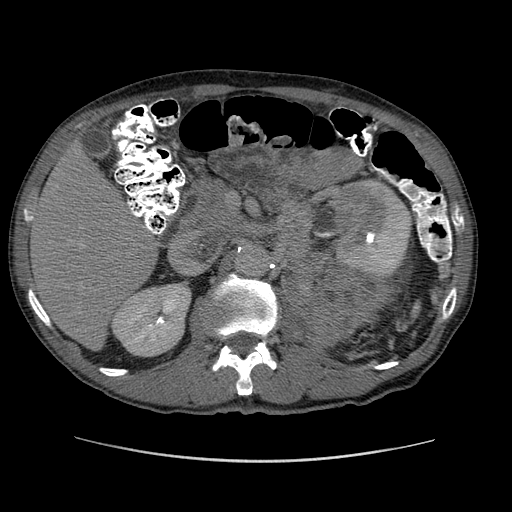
Axial slice of a delayed-phase CT, soft-tissue window (W 450, L 110).
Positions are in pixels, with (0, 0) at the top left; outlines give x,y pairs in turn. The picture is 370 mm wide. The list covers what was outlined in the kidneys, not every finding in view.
The right kidney is seen (64 × 48 mm, about 150 HU); outline (171,283,187,285,191,299,185,329,173,348,158,355,144,357,133,355,122,347,112,330,114,315,122,303,148,287). Left kidney (part 1 of 2): 13 × 7 mm; outline (331,188,339,188,337,194,329,201,327,201,325,198,325,191). The picture shows the left kidney (part 2 of 2), averaging 140 HU; outline (364,180,383,183,398,195,410,213,411,233,406,254,401,267,391,276,364,270,342,261,329,243,319,235,336,228,356,232,374,231,383,225,385,216,383,203,370,197,357,186,344,186,347,184). A mass in the left kidney is seen (113 × 82 mm, about 75 HU); outline (356,186,369,197,383,204,382,225,375,230,356,232,335,227,319,233,319,245,325,246,324,241,326,241,336,256,350,266,393,276,394,293,392,300,378,312,379,319,374,325,358,328,346,339,332,340,309,330,297,307,287,300,281,278,287,260,299,253,301,245,306,242,303,239,310,241,313,236,311,229,305,237,300,230,300,224,313,209,327,209,328,202,341,187).
The mass in the left kidney proved to be clear cell RCC.